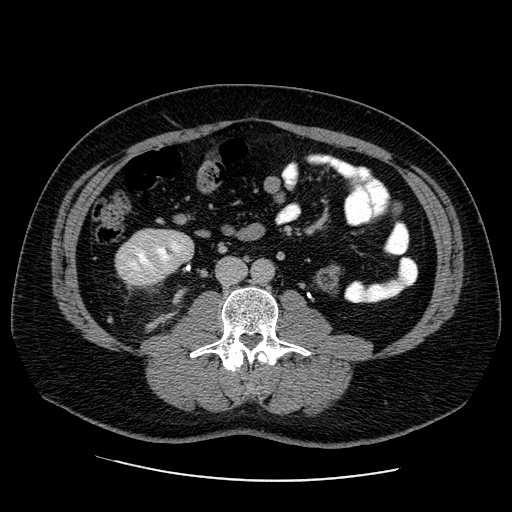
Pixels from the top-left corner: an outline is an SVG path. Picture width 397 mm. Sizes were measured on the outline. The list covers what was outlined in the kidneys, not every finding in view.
[{"finding": "right kidney", "details": "6.4 × 4.4 cm, mean 130 HU", "outline": "M145 228L172 229L188 235L193 244L190 262L180 266L163 281L145 288L127 284L118 277L114 265L115 254L135 231Z"}]
Contrast-enhanced CT (delayed phase), axial slice, soft-tissue window (W 360, L 60).